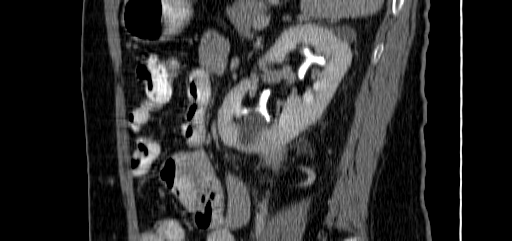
Contrast-enhanced CT (delayed phase), sagittal reformat, soft-tissue window.
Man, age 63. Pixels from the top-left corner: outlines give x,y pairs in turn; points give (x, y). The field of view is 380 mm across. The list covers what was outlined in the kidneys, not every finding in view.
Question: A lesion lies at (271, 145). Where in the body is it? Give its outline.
Answer: Edge of the tumor in the left kidney, 3.5 cm in long axis; outline (270,128,278,128,282,135,291,140,287,144,286,158,282,164,283,167,277,171,273,171,270,167,262,165,257,154,247,153,245,151,249,140,262,130).
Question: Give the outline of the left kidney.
Answer: Outline (300,22,312,22,328,26,341,42,349,43,352,54,351,64,316,123,293,139,283,135,277,127,262,129,249,140,244,151,223,143,219,137,216,120,217,111,226,93,245,77,259,72,259,58,286,28).